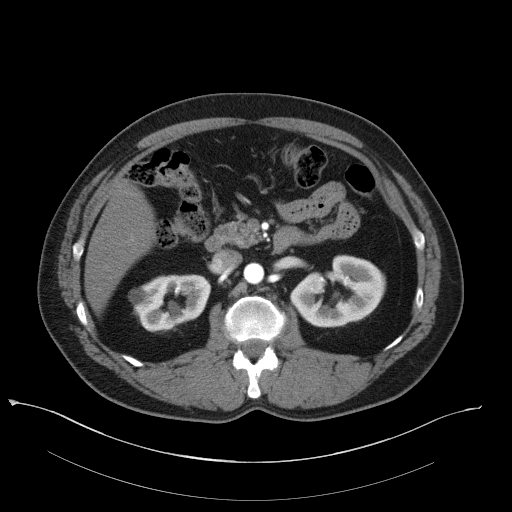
Picture 1: Axial slice of an arterial-phase CT, soft-tissue window (W 400, L 50).
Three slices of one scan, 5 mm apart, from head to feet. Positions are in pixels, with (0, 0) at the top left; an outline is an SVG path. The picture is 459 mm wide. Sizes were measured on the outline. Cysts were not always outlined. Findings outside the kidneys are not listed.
The right kidney is seen (73 × 49 mm); outline M198 274L208 280L210 291L202 312L194 319L169 330L152 331L141 326L134 313L133 305L143 303L148 298L145 290L140 286L159 275Z. The picture shows the left kidney, 88 mm in long axis; outline M337 255L365 259L384 274L386 286L376 307L361 319L344 325H312L290 300L292 290L300 280L312 272L322 274L331 270L332 261Z.
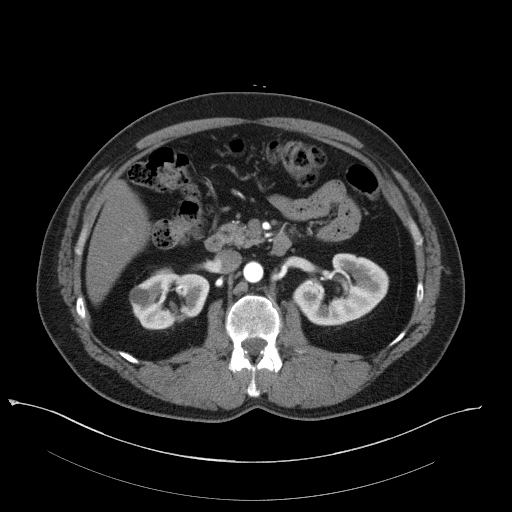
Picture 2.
The right kidney is seen (74 × 50 mm); outline M170 268L177 274H199L207 279L209 285L207 297L200 312L165 329L151 330L141 325L133 313L131 303L145 305L150 298L148 290L136 285L159 269Z. The left kidney is seen (88 mm in long axis); outline M336 254H352L369 259L385 270L388 284L382 300L366 314L340 325L313 323L292 298L295 289L310 274L323 269L331 270L332 259Z.
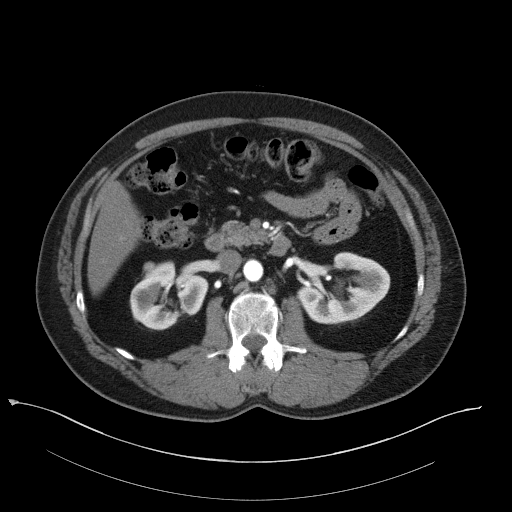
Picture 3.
The right kidney is seen (75 × 54 mm); outline M171 261L177 273L183 267L207 280V292L197 313L182 315L175 324L165 329L146 327L134 319L131 313V290L144 273L154 271L156 264Z. The picture shows the left kidney, 86 mm in long axis; outline M341 252L372 259L386 270L390 282L386 295L356 319L332 324L317 322L310 319L296 295L305 280L332 264L335 254Z.